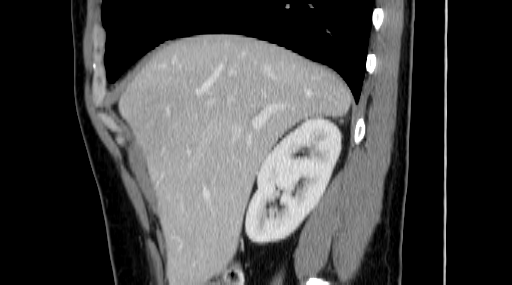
Contrast-enhanced CT, sagittal reformat, soft-tissue window.
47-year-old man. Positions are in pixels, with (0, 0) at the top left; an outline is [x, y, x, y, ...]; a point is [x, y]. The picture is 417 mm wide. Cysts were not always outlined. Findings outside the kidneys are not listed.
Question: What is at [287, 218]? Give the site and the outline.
Answer: Right kidney, 11.8 cm in long axis; outline [314, 116, 331, 120, 338, 126, 342, 135, 341, 151, 319, 201, 297, 229, 281, 241, 269, 241, 265, 244, 257, 244, 252, 241, 245, 229, 245, 219, 251, 197, 257, 188, 257, 176, 262, 162, 276, 144, 304, 120].